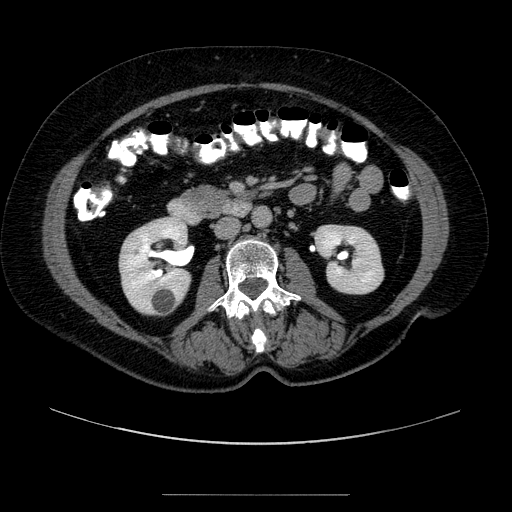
Picture 1: Axial slice of a delayed-phase CT, soft-tissue window (W 400, L 90).
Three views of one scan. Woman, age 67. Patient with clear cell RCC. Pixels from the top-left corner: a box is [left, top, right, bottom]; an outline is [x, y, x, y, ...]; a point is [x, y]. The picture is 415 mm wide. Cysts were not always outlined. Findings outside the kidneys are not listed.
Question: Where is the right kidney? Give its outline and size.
Answer: Outline [156, 218, 179, 218, 187, 227, 187, 252, 190, 260, 186, 267, 191, 273, 189, 289, 172, 313, 161, 316, 143, 315, 131, 307, 121, 287, 118, 270, 121, 245, 132, 230], 8.4 × 6.4 cm.
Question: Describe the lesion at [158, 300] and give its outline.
Answer: Cyst in the middle part of the right kidney, 2.1 × 2.0 cm, averaging 30 HU; outline [161, 288, 168, 289, 173, 292, 175, 298, 173, 307, 167, 313, 156, 312, 151, 303, 153, 294].
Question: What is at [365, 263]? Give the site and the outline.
Answer: Left kidney, 6.9 × 5.3 cm; outline [326, 224, 355, 226, 373, 236, 377, 242, 384, 277, 376, 290, 364, 294, 350, 294, 336, 291, 329, 286, 326, 277, 327, 262, 316, 251, 313, 235, 317, 227].
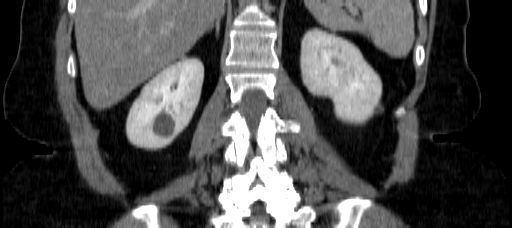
Picture 2: Coronal reformat of a delayed-phase CT, soft-tissue window (W 400, L 90).
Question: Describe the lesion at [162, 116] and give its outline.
Answer: Cyst in the middle part of the right kidney, 2.3 × 1.9 cm; outline [161, 111, 167, 111, 175, 124, 173, 134, 166, 138, 161, 138, 154, 134, 152, 127, 155, 115].
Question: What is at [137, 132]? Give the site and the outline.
Answer: Right kidney, mean 180 HU; outline [186, 55, 200, 59, 204, 66, 200, 98, 185, 128, 166, 147, 147, 150, 134, 147, 126, 135, 125, 127, 132, 102, 144, 83].
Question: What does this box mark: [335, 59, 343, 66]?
Answer: Outer part of the cyst in the upper pole of the left kidney, 0.8 cm in long axis.
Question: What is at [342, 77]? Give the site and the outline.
Answer: Left kidney, 8.9 × 5.3 cm, mean 170 HU; outline [310, 28, 321, 28, 350, 40, 378, 74, 382, 87, 379, 103, 373, 108, 372, 116, 361, 125, 342, 122, 335, 115, 329, 99, 312, 94, 304, 85, 300, 66, 301, 41].
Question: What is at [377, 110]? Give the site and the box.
Answer: Left renal cyst, 0.9 × 0.7 cm, about 15 HU; box [373, 105, 383, 113].
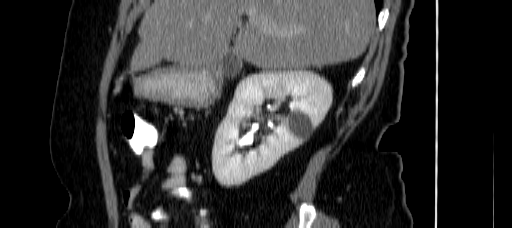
Picture 3: Sagittal reformat of a delayed-phase CT, soft-tissue window (W 400, L 90).
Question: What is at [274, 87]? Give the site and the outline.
Answer: Right kidney, 12.2 × 7.2 cm; outline [260, 71, 313, 71, 325, 77, 332, 87, 332, 100, 316, 128, 308, 114, 302, 110, 292, 111, 287, 118, 289, 131, 295, 137, 303, 139, 303, 144, 280, 157, 271, 168, 237, 187, 225, 187, 219, 184, 212, 167, 216, 129, 242, 77].
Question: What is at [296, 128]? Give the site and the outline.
Answer: Cyst in the middle part of the right kidney, 2.6 cm in long axis, about 30 HU; outline [292, 111, 302, 111, 308, 114, 311, 120, 313, 131, 305, 140, 295, 137, 289, 131, 288, 119].
Whole cyst in the middle part of the right kidney: 2.1 × 2.0 cm across and 2.5 cm from top to bottom; volume about 5.2 mL.